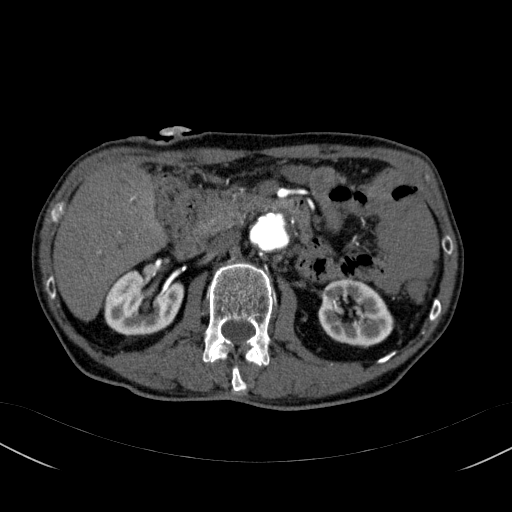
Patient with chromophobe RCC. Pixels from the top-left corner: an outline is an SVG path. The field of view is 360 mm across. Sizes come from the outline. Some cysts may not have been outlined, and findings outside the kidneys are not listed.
The right kidney is seen (60 × 47 mm); outline M137 271L153 276L150 283L158 279L156 294L168 277L182 285L183 294L177 313L162 329L148 334L127 335L114 331L104 316L107 296L117 279L128 272Z. Left kidney: 57 mm in long axis; outline M340 279L357 280L380 294L393 318V329L384 340L366 347L350 345L332 338L324 332L318 316L325 286Z.
Axial slice of an arterial-phase CT, soft-tissue window, mean of 3 thin slices.